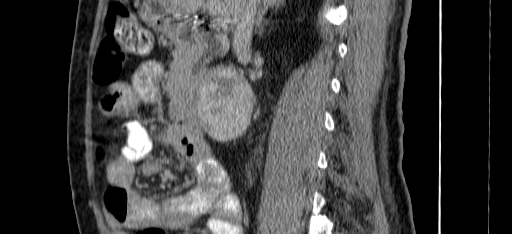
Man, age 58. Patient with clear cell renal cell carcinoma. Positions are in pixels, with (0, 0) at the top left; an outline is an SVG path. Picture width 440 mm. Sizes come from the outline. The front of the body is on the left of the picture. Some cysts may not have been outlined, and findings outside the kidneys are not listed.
[{"finding": "right renal mass", "details": "6.7 cm in long axis, about 90 HU", "outline": "M231 65L243 72L256 96V103L250 115V124L244 133L223 142L210 137L196 113L197 92L210 68Z"}]
Sagittal reformat of a contrast-enhanced CT, soft-tissue window (W 360, L 60).